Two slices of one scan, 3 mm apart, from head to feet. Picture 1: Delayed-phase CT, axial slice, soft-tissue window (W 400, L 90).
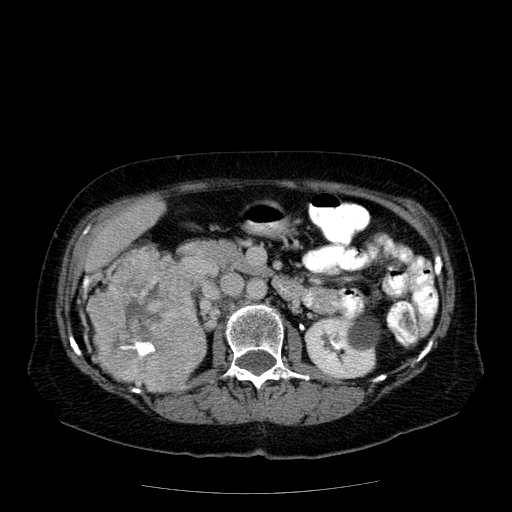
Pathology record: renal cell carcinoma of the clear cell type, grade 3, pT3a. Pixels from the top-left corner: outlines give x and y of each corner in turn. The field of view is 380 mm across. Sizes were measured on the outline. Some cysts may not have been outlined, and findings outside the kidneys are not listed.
[{"finding": "right renal mass", "details": "11.2 × 8.2 cm, mean 125 HU", "outline": "<outline>144 245 154 245 161 253 170 255 191 275 193 281 192 295 197 319 204 332 206 349 203 358 190 375 184 389 180 391 153 392 140 381 127 382 115 379 102 368 93 342 94 328 86 309 90 297 101 291 108 283 114 263 121 255</outline>"}, {"finding": "left kidney", "details": "5.7 × 4.4 cm, averaging 175 HU", "outline": "<outline>340 317 351 320 346 330 348 343 358 351 374 348 373 368 364 375 352 378 336 378 324 373 308 355 305 341 306 330 313 322 323 318</outline>"}, {"finding": "left renal cyst", "details": "2.9 cm in long axis, averaging 25 HU", "outline": "<outline>362 315 369 315 376 318 379 324 380 332 379 339 374 347 366 350 358 350 352 348 349 345 347 340 347 331 350 321</outline>"}]
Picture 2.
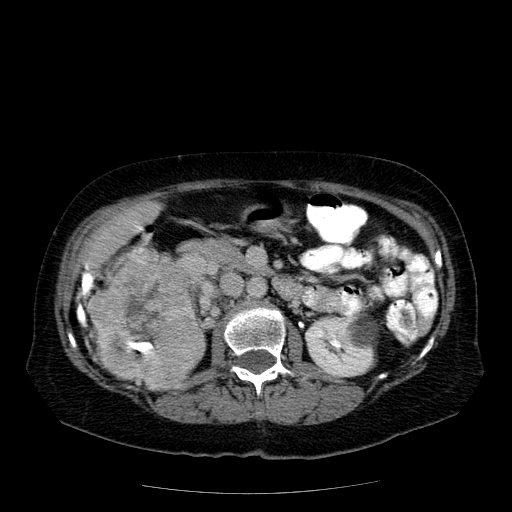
[{"finding": "right kidney", "details": "about 185 HU", "outline": "<outline>129 343 138 343 140 347 146 353 141 357 136 357 130 349 126 348 126 346</outline>"}, {"finding": "right renal mass", "details": "11.1 cm in long axis, mean 120 HU", "outline": "<outline>136 246 152 246 161 255 170 256 188 272 193 281 190 291 195 303 196 320 203 331 205 348 202 357 183 381 181 388 151 390 140 378 124 379 117 377 103 367 96 343 96 330 86 307 91 295 104 287 118 256</outline>"}, {"finding": "left kidney", "details": "5.6 cm in long axis, averaging 175 HU", "outline": "<outline>336 316 352 319 346 327 348 341 355 348 372 348 372 366 362 374 348 377 334 376 325 372 313 362 308 352 305 339 306 330 322 317</outline>"}, {"finding": "left renal cyst", "details": "2.6 × 2.4 cm", "outline": "<outline>362 315 371 316 378 325 376 343 372 347 355 347 352 345 348 338 347 326 352 321</outline>"}]